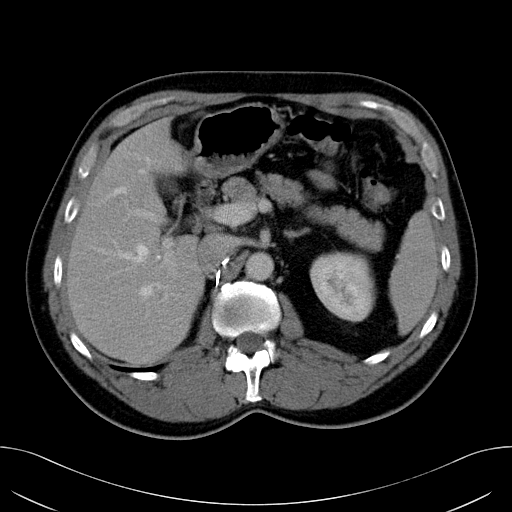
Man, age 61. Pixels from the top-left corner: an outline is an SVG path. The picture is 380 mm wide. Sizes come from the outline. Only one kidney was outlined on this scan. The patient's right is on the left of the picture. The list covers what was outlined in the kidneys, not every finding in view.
- Left kidney: 58 × 47 mm, mean 140 HU; outline M332 252H347L360 254L366 257L374 281L375 299L371 311L365 318L359 321L343 319L334 315L323 305L313 289L309 275L311 264L316 257Z
Contrast-enhanced CT (venous phase), axial slice, soft-tissue window (W 400, L 90).